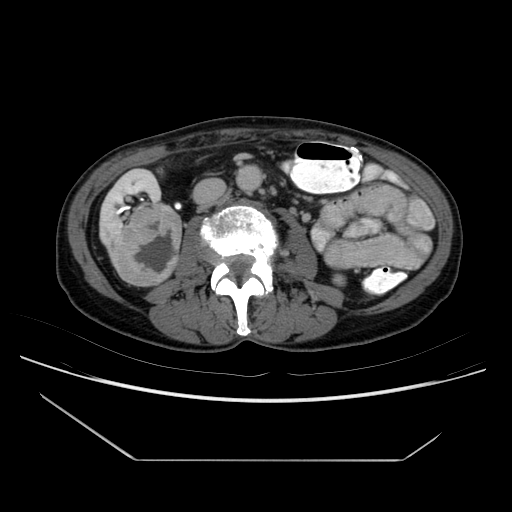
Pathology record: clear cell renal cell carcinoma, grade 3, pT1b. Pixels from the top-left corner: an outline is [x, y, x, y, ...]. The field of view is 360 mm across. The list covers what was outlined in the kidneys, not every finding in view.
The picture shows the right kidney, outline [132, 168, 146, 168, 157, 178, 163, 202, 173, 209, 159, 205, 135, 209, 112, 239, 110, 258, 114, 267, 99, 237, 100, 206, 119, 176]. A tumor in the right kidney is seen (6.2 × 4.8 cm); outline [155, 206, 170, 208, 179, 215, 181, 222, 178, 256, 172, 273, 152, 286, 135, 286, 127, 283, 118, 276, 111, 258, 111, 246, 117, 231, 136, 209]. The left kidney is seen (1.1 × 0.8 cm); outline [334, 274, 341, 274, 345, 277, 345, 284, 340, 286, 334, 284].
Axial slice of a contrast-enhanced CT, soft-tissue window (W 450, L 110).